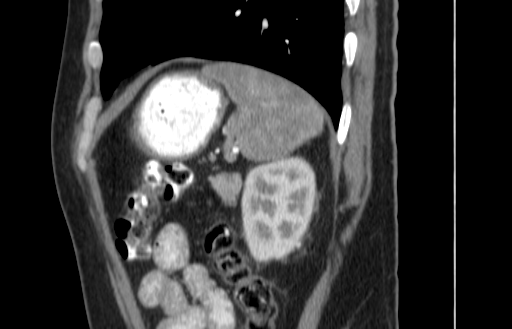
Arterial-phase CT, sagittal reformat, soft-tissue window (W 400, L 40).
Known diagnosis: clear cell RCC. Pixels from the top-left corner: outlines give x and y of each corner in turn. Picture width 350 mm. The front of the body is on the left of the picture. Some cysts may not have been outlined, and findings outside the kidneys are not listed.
The left kidney is seen (7.8 × 5.1 cm, averaging 115 HU); <outline>290 156 299 156 312 168 315 177 316 195 311 220 301 243 285 259 258 261 253 259 249 251 242 227 241 200 247 175 251 168</outline>.